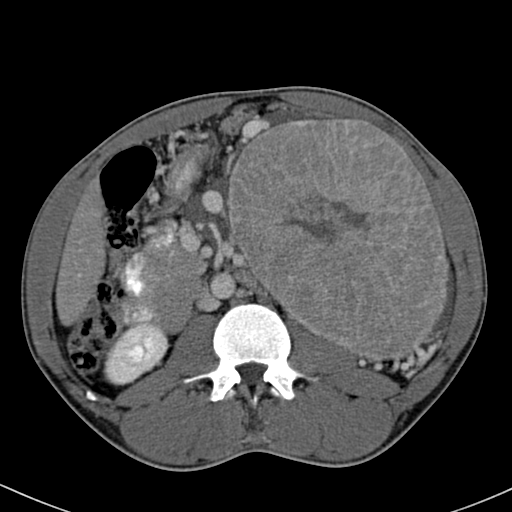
Contrast-enhanced CT, axial slice, soft-tissue window (W 450, L 110).
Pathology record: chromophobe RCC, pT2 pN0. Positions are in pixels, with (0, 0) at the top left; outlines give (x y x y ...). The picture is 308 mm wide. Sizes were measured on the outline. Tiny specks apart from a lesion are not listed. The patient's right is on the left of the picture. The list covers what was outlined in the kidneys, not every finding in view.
- Right kidney: 46 × 29 mm, mean 205 HU; outline (137 324 151 324 165 333 168 348 160 364 125 384 112 384 103 377 103 360 107 350 123 330)
- Region outlined for the tumor in the left kidney: outline (290 121 358 121 383 132 410 163 415 184 414 187 422 186 428 193 438 218 449 265 443 311 427 340 403 358 371 360 360 357 342 346 310 332 289 317 281 304 254 277 232 237 228 193 229 178 239 154 260 133 279 123)